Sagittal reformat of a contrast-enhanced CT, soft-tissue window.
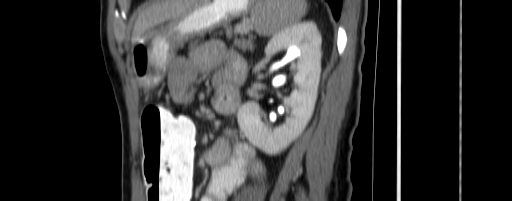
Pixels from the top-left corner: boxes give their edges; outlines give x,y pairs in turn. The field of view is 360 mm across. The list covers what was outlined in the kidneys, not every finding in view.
Left kidney (part 1 of 2): 4 × 4 mm; box (left=269, top=98, right=273, bottom=102). The left kidney (part 2 of 2) is seen; outline (303,21,312,21,321,37,320,73,313,112,302,132,286,149,273,155,264,153,243,135,237,113,243,103,261,94,258,104,263,110,268,113,274,110,280,99,262,86,271,82,270,77,266,76,267,67,281,59,284,52,278,52,270,59,266,56,266,47,277,32).